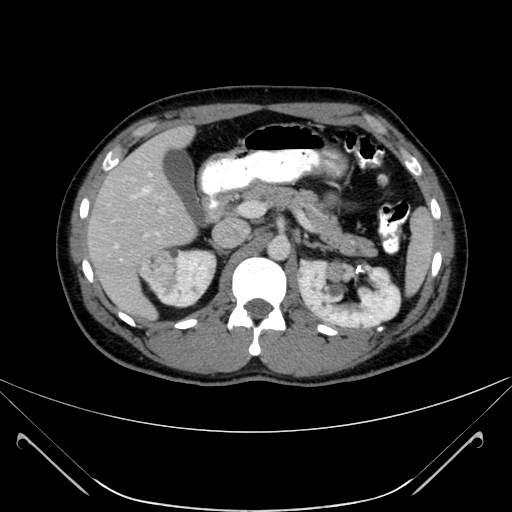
Picture 1: Contrast-enhanced CT (venous phase), axial slice, soft-tissue window (W 360, L 60).
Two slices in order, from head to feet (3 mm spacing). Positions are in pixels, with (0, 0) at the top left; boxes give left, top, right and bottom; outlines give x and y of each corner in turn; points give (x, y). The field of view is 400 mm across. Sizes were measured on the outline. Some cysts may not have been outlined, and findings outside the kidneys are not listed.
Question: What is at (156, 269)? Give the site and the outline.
Answer: Right renal mass, 3.6 × 2.9 cm; <outline>172 248 178 249 178 255 176 260 177 266 176 272 174 278 169 283 162 286 149 284 146 283 139 275 139 265 143 256 148 252 168 250</outline>.
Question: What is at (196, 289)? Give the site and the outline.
Answer: Right kidney; <outline>179 249 213 252 216 259 214 275 195 304 176 307 157 299 148 284 163 287 172 281 177 273</outline>.
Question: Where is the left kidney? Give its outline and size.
Answer: <outline>322 260 328 262 325 273 329 285 327 292 333 297 343 293 339 302 342 304 358 301 357 290 359 287 372 287 365 273 359 272 343 279 343 264 354 270 366 264 385 268 400 295 396 315 369 327 349 327 323 321 306 307 301 297 298 274 301 261</outline>, 8.6 cm in long axis.
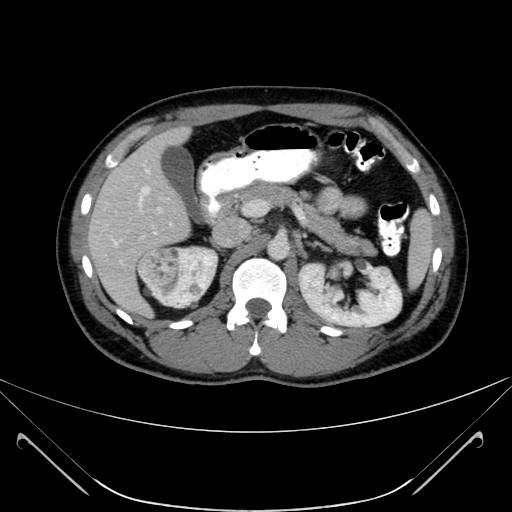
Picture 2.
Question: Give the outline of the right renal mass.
Answer: <outline>160 248 176 250 178 253 178 273 176 280 161 289 151 287 152 292 151 296 143 295 145 283 137 271 137 265 140 258 146 252</outline>, 4.4 × 3.2 cm.
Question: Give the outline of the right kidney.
Answer: <outline>200 246 217 252 218 260 215 274 200 299 191 300 187 307 175 308 162 305 151 296 151 287 161 290 177 277 179 252 170 247</outline>.
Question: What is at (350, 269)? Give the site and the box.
Answer: Left kidney (part 1 of 2), 0.9 cm in long axis; <box>344 264 351 275</box>.
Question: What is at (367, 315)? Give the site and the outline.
Answer: Left kidney (part 2 of 2), 8.5 × 5.4 cm; <outline>366 262 373 267 384 266 390 269 401 291 402 302 396 316 386 323 374 326 347 326 329 323 312 311 302 297 299 273 301 267 305 264 323 263 327 276 325 281 339 285 351 305 357 303 356 290 368 287 367 279 359 269 365 267</outline>.
Tissue diagnosis of the right renal mass: renal cell carcinoma of the clear cell type.